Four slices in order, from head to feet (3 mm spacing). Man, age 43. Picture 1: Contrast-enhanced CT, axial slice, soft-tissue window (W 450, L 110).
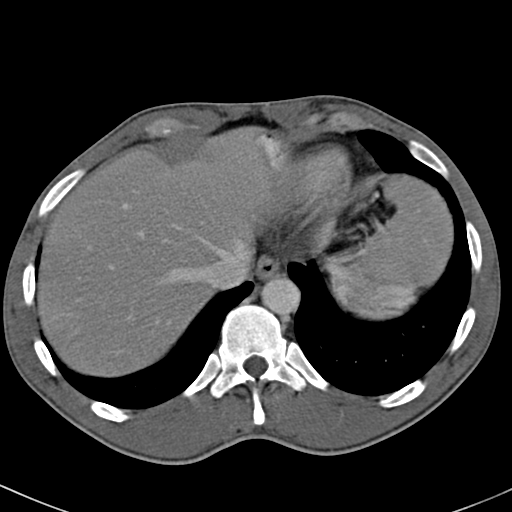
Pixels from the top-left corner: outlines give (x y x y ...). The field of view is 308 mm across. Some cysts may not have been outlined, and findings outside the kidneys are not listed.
- Outer part of the region outlined for the mass in the left kidney: outline (355 245 364 245 365 252 359 261 361 271 399 287 412 287 419 291 414 302 397 316 361 317 345 309 335 298 330 286 329 275 323 267 324 260)
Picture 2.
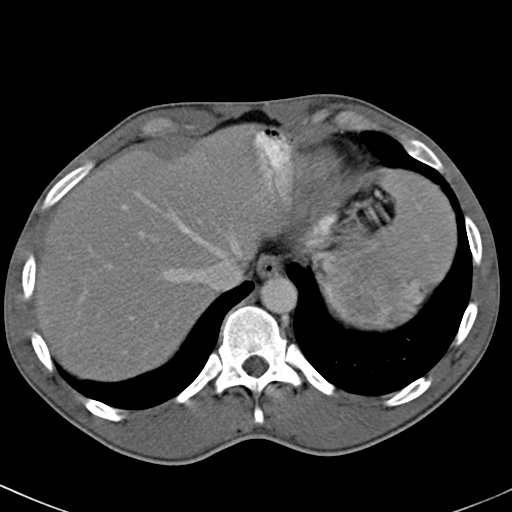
- Outer part of the region outlined for the mass in the left kidney: outline (358 218 366 230 373 234 377 248 374 261 378 266 395 279 417 279 430 289 417 312 398 326 384 329 353 326 335 316 325 301 313 259 318 253 333 248 333 228 344 219)
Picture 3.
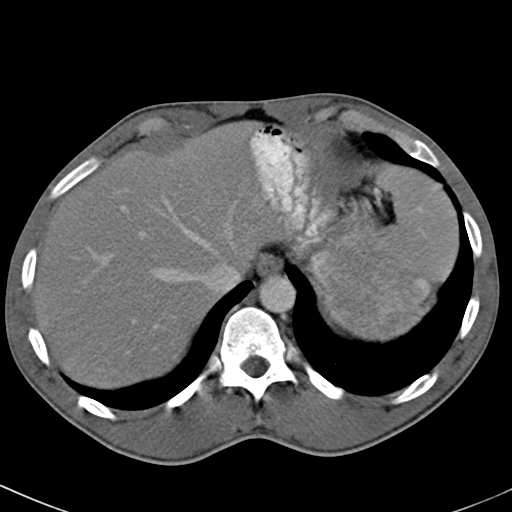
- Edge of the region outlined for the mass in the left kidney: outline (351 206 369 207 382 226 385 256 394 266 420 275 435 287 435 302 429 312 408 331 387 340 366 339 336 331 320 312 317 294 307 274 310 257 322 246 324 228 327 222 347 211)
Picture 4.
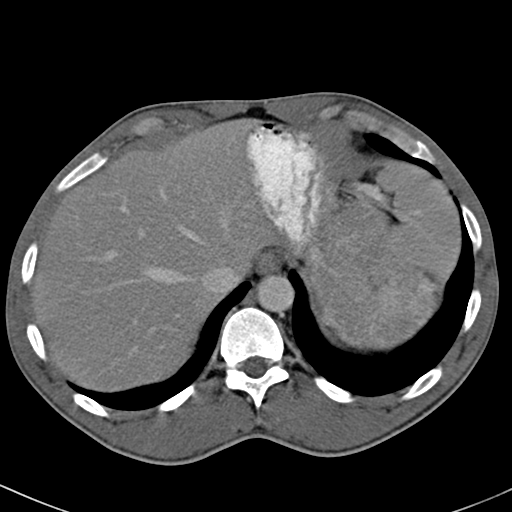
- Region outlined for the mass in the left kidney: outline (354 197 372 199 393 224 390 242 398 258 422 269 441 284 440 302 432 316 409 338 393 347 360 349 336 343 320 326 302 274 304 259 314 241 314 228 319 212 327 202 339 203)